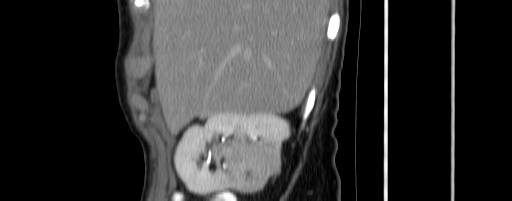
Sagittal reformat of a contrast-enhanced CT, soft-tissue window.
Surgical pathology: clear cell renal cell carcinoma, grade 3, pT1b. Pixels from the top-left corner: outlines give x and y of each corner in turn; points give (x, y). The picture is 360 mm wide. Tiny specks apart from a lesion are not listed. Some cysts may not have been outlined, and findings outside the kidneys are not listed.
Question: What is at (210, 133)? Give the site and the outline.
Answer: Right kidney; <outline>215 113 272 113 289 122 290 134 281 150 268 140 232 140 224 147 227 179 234 189 217 189 203 196 194 194 182 183 175 170 174 152 182 132 192 124 203 123</outline>.
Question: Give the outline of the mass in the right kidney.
Answer: <outline>232 141 268 141 278 148 281 168 277 174 269 177 259 191 242 194 232 187 228 178 223 151</outline>, 4.3 × 4.0 cm.